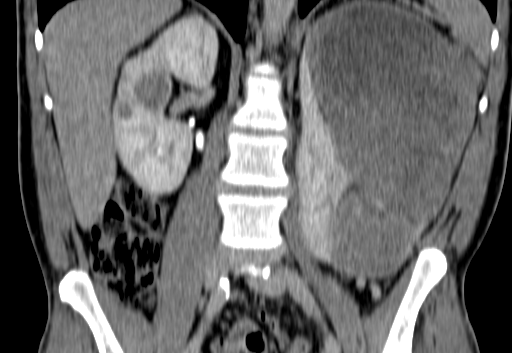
Coronal reformat of a delayed-phase CT, soft-tissue window (W 300, L 70).
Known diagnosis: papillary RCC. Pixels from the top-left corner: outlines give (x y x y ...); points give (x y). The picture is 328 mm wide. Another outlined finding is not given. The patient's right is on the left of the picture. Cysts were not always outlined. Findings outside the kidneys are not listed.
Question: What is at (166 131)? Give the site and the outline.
Answer: Right kidney, about 120 HU; outline (197 12 214 22 217 35 217 61 210 86 200 93 186 95 184 92 186 86 159 67 145 73 134 85 138 102 145 110 165 108 167 114 171 106 176 106 179 110 179 117 191 129 193 137 190 162 182 183 169 194 151 196 136 187 122 168 113 141 112 106 120 68 132 54 148 46 166 26 180 17).
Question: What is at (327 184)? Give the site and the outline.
Answer: Left kidney, about 120 HU; outline (302 56 309 77 311 94 323 120 338 179 337 193 328 199 324 218 323 238 327 255 326 259 315 256 305 245 298 225 300 223 298 213 300 210 300 185 296 161 301 136 301 100 298 92).